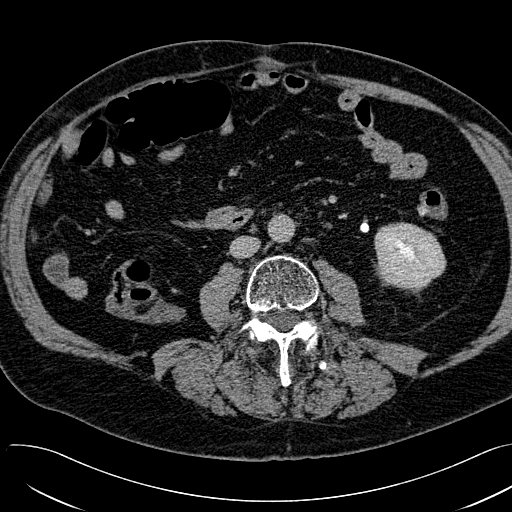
Picture 1: Axial slice of a contrast-enhanced CT (delayed phase), soft-tissue window (W 350, L 50).
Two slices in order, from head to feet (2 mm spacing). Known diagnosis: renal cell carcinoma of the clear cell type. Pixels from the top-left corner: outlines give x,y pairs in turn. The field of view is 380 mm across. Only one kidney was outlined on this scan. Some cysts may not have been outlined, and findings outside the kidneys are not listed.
FINDINGS: The left kidney is seen (58 mm in long axis); outline (404,222,433,233,445,257,446,264,443,273,416,291,382,284,376,270,375,235,382,226).
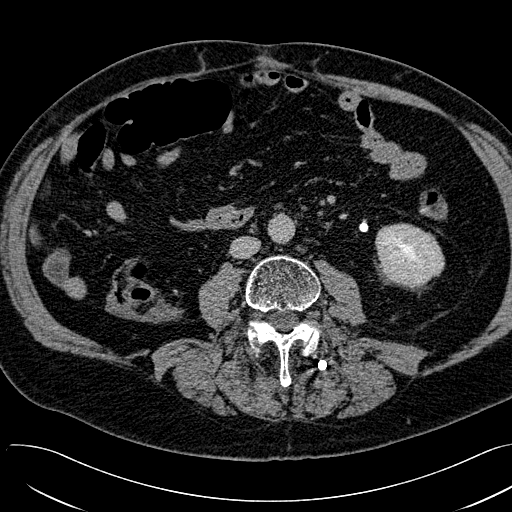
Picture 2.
FINDINGS: Left kidney: 57 × 49 mm; outline (408,223,435,235,445,262,441,274,414,289,385,283,378,271,375,246,377,232,383,226).